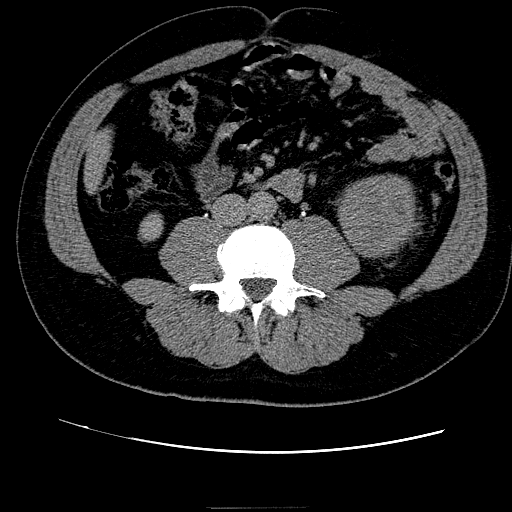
Picture 1: Axial slice of a contrast-enhanced CT (delayed phase), soft-tissue window (W 300, L 70), mean of 5 thin slices.
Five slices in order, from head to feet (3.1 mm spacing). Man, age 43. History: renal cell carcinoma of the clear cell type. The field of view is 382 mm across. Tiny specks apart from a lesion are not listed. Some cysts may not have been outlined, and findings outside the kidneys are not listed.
Right kidney: 24 × 17 mm. Left renal mass: 67 × 60 mm.
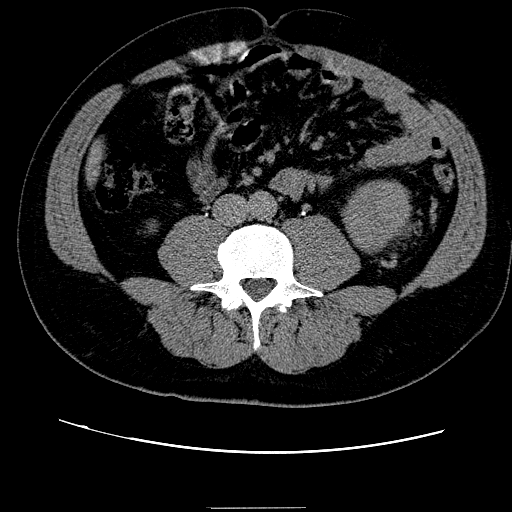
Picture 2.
Right kidney: 10 × 7 mm. Edge of the left renal mass: 59 × 50 mm.
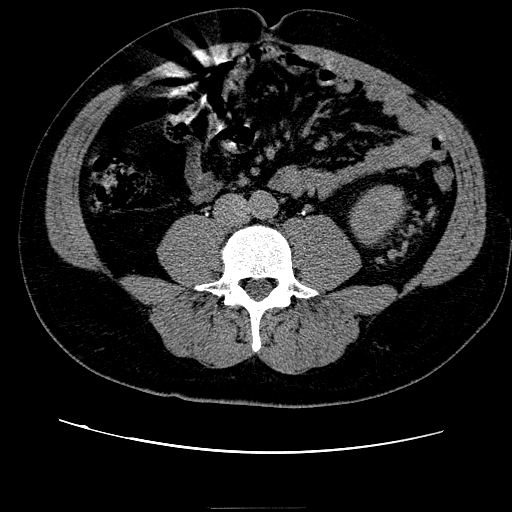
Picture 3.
The picture shows the edge of the left renal mass, 51 × 35 mm.
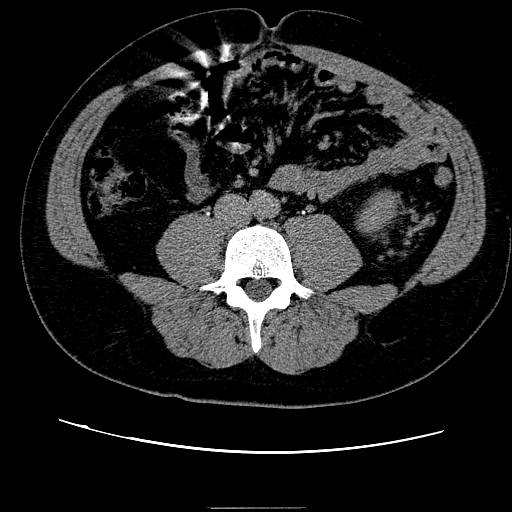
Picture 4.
The edge of the left renal mass is seen (43 × 25 mm).
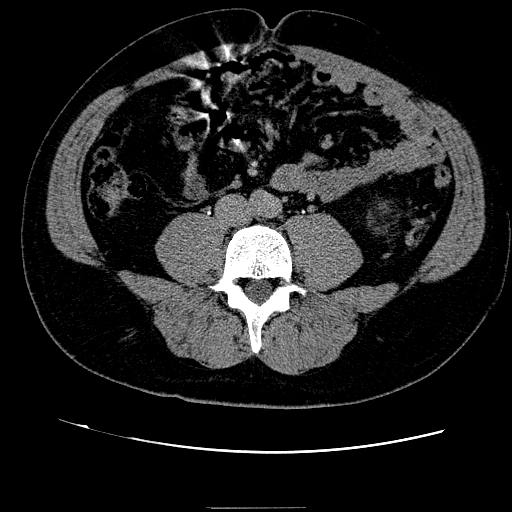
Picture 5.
The picture shows the outer part of the left renal mass, 14 mm in long axis.